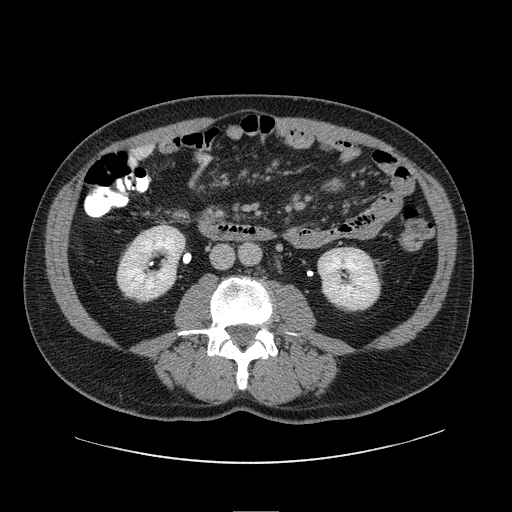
Picture 1: Delayed-phase CT, axial slice, soft-tissue window (W 400, L 50).
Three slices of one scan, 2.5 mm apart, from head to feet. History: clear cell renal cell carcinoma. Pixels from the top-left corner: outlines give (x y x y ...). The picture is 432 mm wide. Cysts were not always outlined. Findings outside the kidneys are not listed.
Right kidney: 73 × 50 mm, about 150 HU; outline (166 225 178 229 185 237 183 259 180 259 176 278 171 287 155 299 147 301 126 297 117 284 116 272 127 246 140 231). The left kidney is seen (61 × 53 mm, mean 150 HU); outline (352 246 371 256 380 283 379 297 371 307 347 311 334 306 324 297 316 265 324 252 335 247).
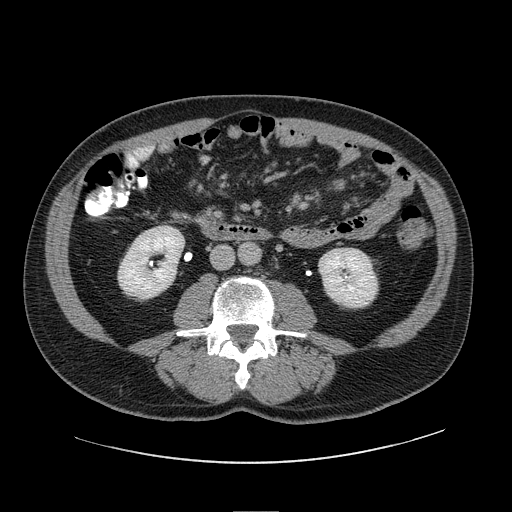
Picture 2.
The picture shows the right kidney, 72 × 48 mm, about 150 HU; outline (159 225 177 228 185 243 172 283 164 291 148 299 134 299 124 294 117 281 117 271 133 240 141 232). The left kidney is seen (59 mm in long axis, about 145 HU); outline (336 247 352 247 370 257 379 283 378 293 371 305 355 309 344 308 325 295 317 266 324 252).
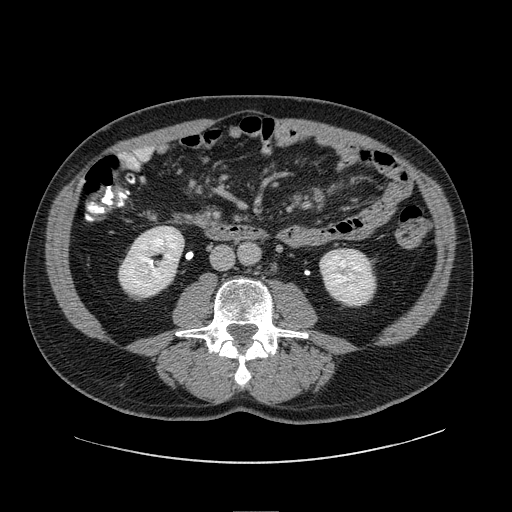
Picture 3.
The picture shows the right kidney, 70 mm in long axis, mean 155 HU; outline (158 226 178 229 183 236 184 245 171 283 156 295 143 299 126 294 119 283 118 268 134 239 146 230). Left kidney: 57 × 46 mm, averaging 145 HU; outline (337 248 353 248 363 252 371 261 376 279 376 290 370 302 358 307 348 307 330 297 325 290 319 271 319 260 324 253).